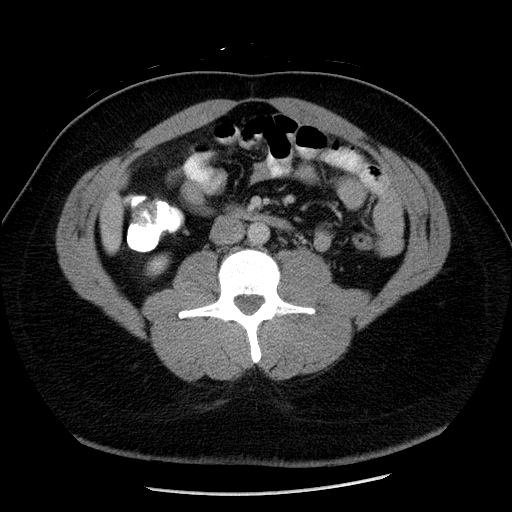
Axial slice of a contrast-enhanced CT (venous phase), soft-tissue window (W 360, L 60).
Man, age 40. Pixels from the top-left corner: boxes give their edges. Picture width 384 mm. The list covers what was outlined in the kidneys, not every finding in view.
- Right kidney: 2.3 × 1.4 cm, averaging 65 HU; box (left=144, top=253, right=170, bottom=278)